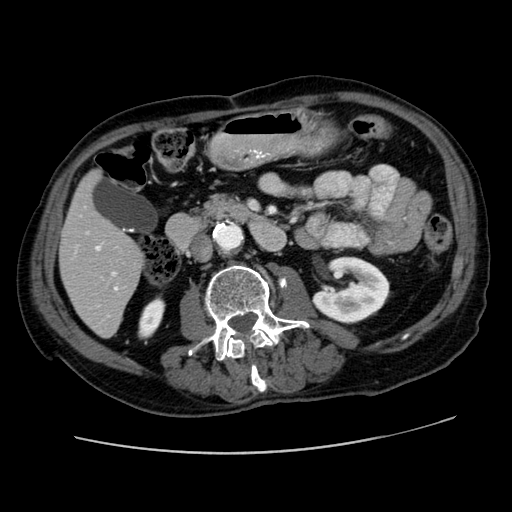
Picture 1: Contrast-enhanced CT, axial slice, soft-tissue window (W 450, L 110).
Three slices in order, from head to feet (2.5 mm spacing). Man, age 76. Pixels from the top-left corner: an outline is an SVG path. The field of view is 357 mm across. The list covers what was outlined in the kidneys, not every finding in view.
The right kidney is seen (31 × 15 mm, averaging 250 HU); outline M157 298L161 299L165 303V308L160 323L151 337L142 339L138 335L139 318L148 302Z. The left kidney is seen (54 × 47 mm); outline M341 257H355L370 263L385 275L388 284V293L382 307L355 322H341L326 315L315 307L313 300L314 295L328 287L341 289L354 281L350 274L345 273L337 276L330 270V261Z.
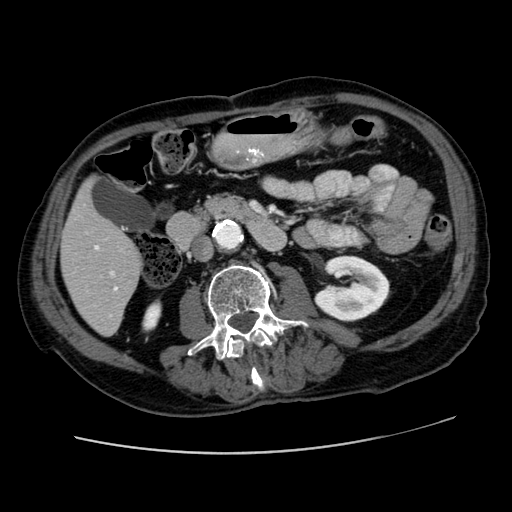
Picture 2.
The right kidney is seen (23 × 11 mm, about 235 HU); outline M157 301L160 303L161 308L157 324L153 329L144 331L142 328L144 313L148 304Z. The picture shows the left kidney, 53 × 46 mm; outline M340 256H354L370 262L382 271L388 282V292L381 307L351 321L329 315L315 301L317 293L328 285L345 287L351 284L350 276H336L326 271L327 261Z.
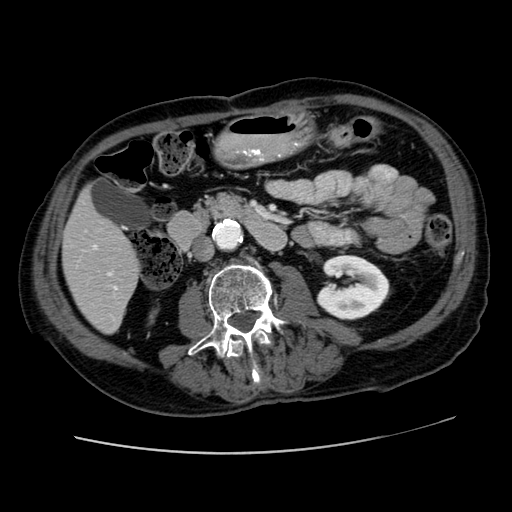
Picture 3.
The picture shows the right kidney, 12 mm in long axis; outline M153 309H156L157 312L152 324H148V315Z. The picture shows the left kidney, 52 mm in long axis; outline M349 255L363 258L378 267L388 284L386 296L380 307L364 316L342 318L320 306L317 296L326 284L345 287L354 282L346 274L327 275L324 269L326 260Z.